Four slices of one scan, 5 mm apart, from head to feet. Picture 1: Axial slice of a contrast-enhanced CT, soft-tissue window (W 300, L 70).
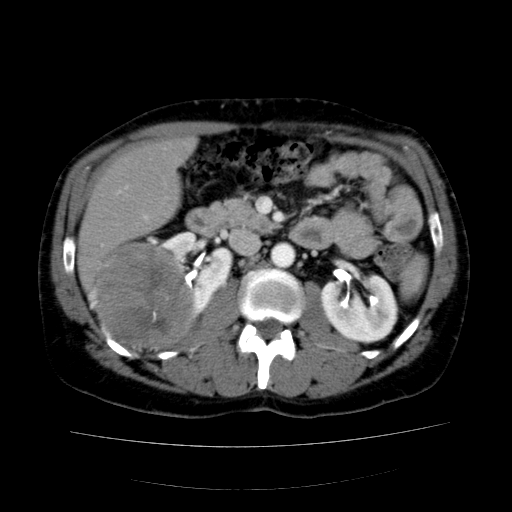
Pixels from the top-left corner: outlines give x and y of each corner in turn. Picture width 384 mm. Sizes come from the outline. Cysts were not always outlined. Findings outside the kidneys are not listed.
FINDINGS:
1. The picture shows a mass in the right kidney, 86 × 74 mm, mean 60 HU; <outline>143 241 159 244 174 252 183 269 185 280 193 292 197 318 188 334 169 348 136 350 111 338 101 329 93 309 94 283 105 257 122 244</outline>.
2. Right kidney: <outline>183 231 192 232 207 241 208 253 215 246 228 248 232 255 231 268 225 283 214 292 198 316 195 311 194 292 185 280 182 267 174 252 160 244</outline>.
3. The picture shows the left kidney, 61 mm in long axis; <outline>357 273 375 274 384 278 390 286 397 305 397 317 391 331 384 338 368 343 341 334 329 321 322 304 322 288 328 281</outline>.
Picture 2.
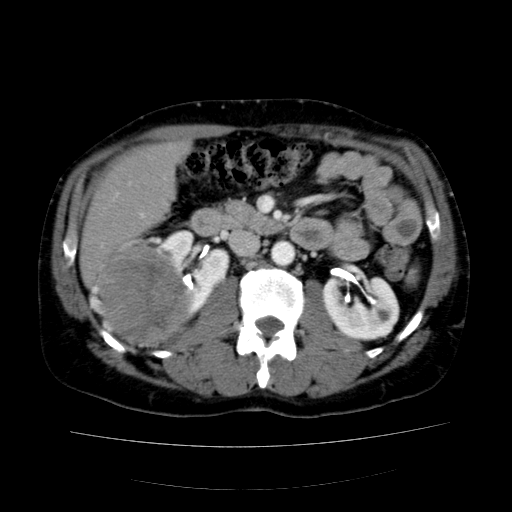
FINDINGS:
1. A mass in the right kidney is seen (82 × 70 mm, about 60 HU); <outline>129 241 142 241 170 253 191 299 191 319 178 332 155 347 140 347 118 338 103 325 97 310 100 302 97 295 97 277 109 256</outline>.
2. Right kidney: <outline>183 229 192 231 196 241 225 249 229 257 225 278 215 285 204 304 192 317 190 291 171 254 158 245 171 232</outline>.
3. The left kidney is seen (62 mm in long axis); <outline>362 273 368 278 376 276 387 281 399 308 398 319 392 330 383 337 370 340 351 337 341 332 329 315 324 302 323 289 328 278</outline>.
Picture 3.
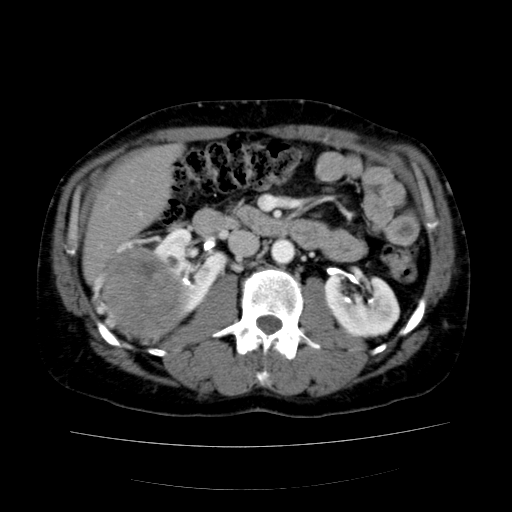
FINDINGS:
1. Mass in the right kidney: 80 × 64 mm, about 65 HU; <outline>131 241 154 247 155 252 164 260 169 256 176 257 178 263 173 271 182 282 187 297 183 310 185 318 155 344 145 345 137 340 130 340 111 328 106 320 105 306 100 297 103 282 101 275 118 248</outline>.
2. Right kidney: <outline>177 228 186 228 193 237 223 252 226 258 224 270 202 301 186 316 184 310 187 292 174 270 178 261 172 255 164 259 155 250 163 236</outline>.
3. The picture shows the left kidney, 62 mm in long axis; <outline>360 271 386 281 399 307 398 319 391 330 382 335 364 337 351 334 339 325 326 299 325 284 329 276</outline>.
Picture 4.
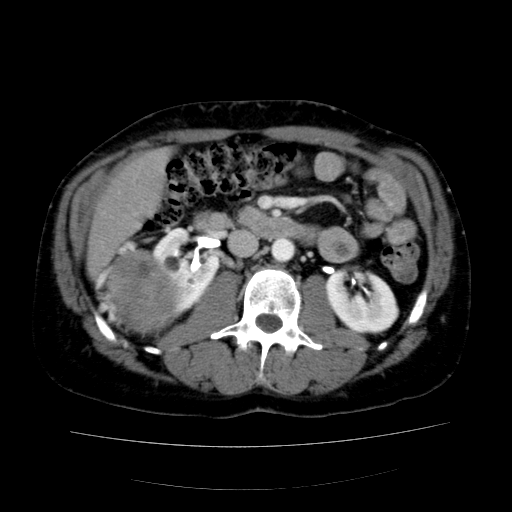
FINDINGS:
1. The picture shows a mass in the right kidney, 70 × 61 mm, mean 60 HU; <outline>125 246 148 250 161 264 169 255 179 261 178 271 170 273 179 287 180 296 176 309 179 315 158 333 145 335 127 331 122 323 114 321 104 299 107 270</outline>.
2. The right kidney is seen; <outline>177 227 187 228 191 235 196 236 201 242 219 250 220 263 199 300 190 309 181 314 177 310 181 297 180 286 171 274 178 271 180 261 177 257 169 254 161 263 151 251 159 238</outline>.
3. The picture shows the left kidney, 60 mm in long axis; <outline>353 266 375 273 389 285 398 309 396 319 388 329 378 333 362 333 348 328 339 319 329 302 326 288 328 277 340 268</outline>.
IMPRESSION: Pathology of the mass in the right kidney: chromophobe RCC.